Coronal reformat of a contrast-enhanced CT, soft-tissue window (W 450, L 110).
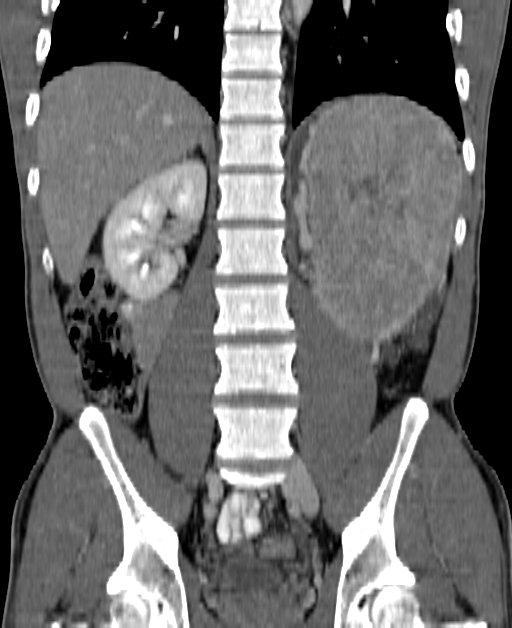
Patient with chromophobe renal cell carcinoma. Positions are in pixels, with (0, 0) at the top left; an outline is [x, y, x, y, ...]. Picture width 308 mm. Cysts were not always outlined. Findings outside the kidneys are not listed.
- Right kidney: 93 × 51 mm; outline [182, 159, 197, 159, 206, 170, 205, 207, 198, 222, 182, 224, 169, 235, 168, 242, 178, 264, 176, 277, 170, 287, 143, 303, 131, 298, 111, 282, 105, 267, 102, 235, 106, 220, 118, 200, 141, 180]
- Region outlined for the mass in the left kidney: outline [343, 95, 403, 95, 425, 106, 449, 126, 460, 159, 463, 178, 458, 207, 450, 229, 449, 258, 443, 277, 427, 303, 399, 333, 391, 338, 380, 341, 376, 339, 367, 343, 360, 338, 349, 338, 320, 312, 317, 301, 310, 292, 308, 271, 312, 241, 303, 218, 302, 155, 317, 111, 327, 101, 338, 99]